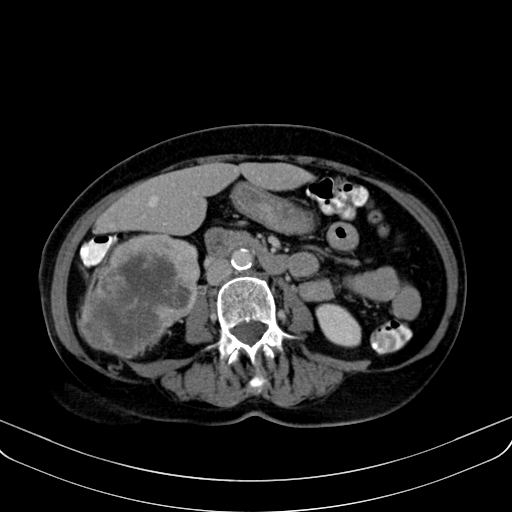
Picture 1: Axial slice of a contrast-enhanced CT (venous phase), soft-tissue window (W 400, L 90).
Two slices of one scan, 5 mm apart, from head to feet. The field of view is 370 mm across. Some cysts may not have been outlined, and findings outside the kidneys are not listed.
- Right renal mass: 10.5 × 7.1 cm, averaging 60 HU
- Left kidney: 4.0 × 2.5 cm, about 155 HU
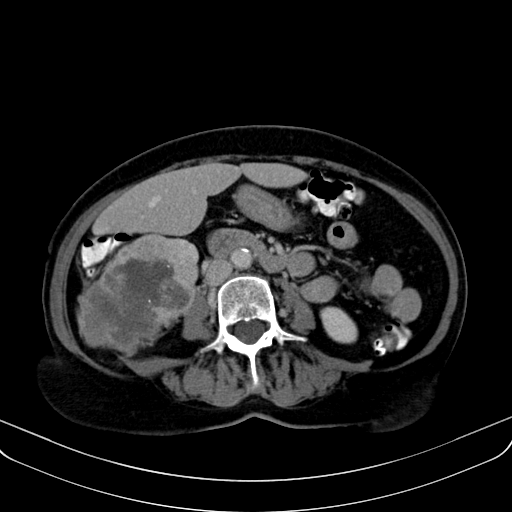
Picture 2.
- Right renal mass: 10.6 × 6.6 cm, mean 60 HU
- Left kidney: 3.3 cm in long axis, averaging 145 HU
Tissue diagnosis of the right renal mass: clear cell RCC.